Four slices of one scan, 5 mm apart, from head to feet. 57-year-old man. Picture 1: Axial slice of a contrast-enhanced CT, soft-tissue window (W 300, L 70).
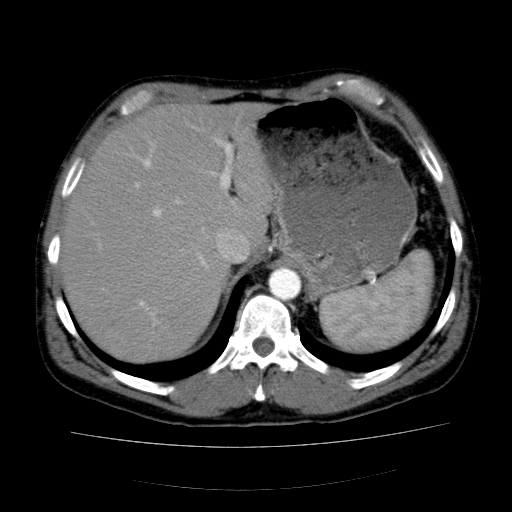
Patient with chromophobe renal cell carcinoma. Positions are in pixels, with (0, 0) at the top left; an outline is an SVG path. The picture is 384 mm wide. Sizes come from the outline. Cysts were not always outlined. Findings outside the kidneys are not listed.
FINDINGS: Outer part of the right renal mass: 22 mm in long axis; outline M190 329L198 331L199 336L192 346L180 351H175L176 335Z.
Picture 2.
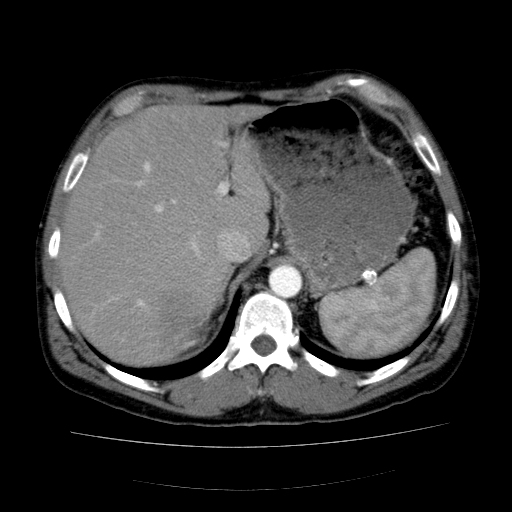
FINDINGS: Outer part of the right renal mass: 45 mm in long axis; outline M169 297L186 298L201 309L205 319L204 334L200 340L176 356L170 354L160 340L158 323L159 310Z.
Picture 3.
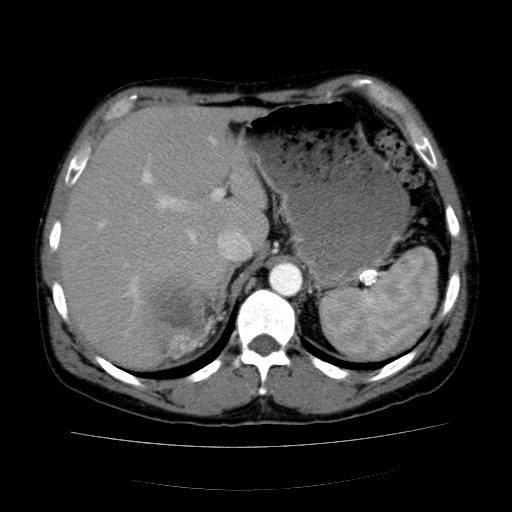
FINDINGS: The outer part of the right renal mass is seen (58 × 44 mm); outline M166 283L188 286L204 296L207 308L204 340L195 350L174 359L159 350L152 336L151 313L145 301L154 289Z.
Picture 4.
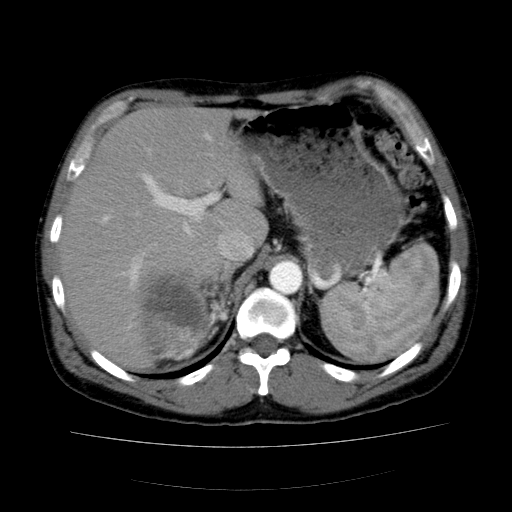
FINDINGS: A right renal mass is seen (71 mm in long axis, averaging 55 HU); outline M147 273H185L203 281L211 324L203 345L192 355L179 360L163 358L152 352L147 344L137 302V290L142 276Z.